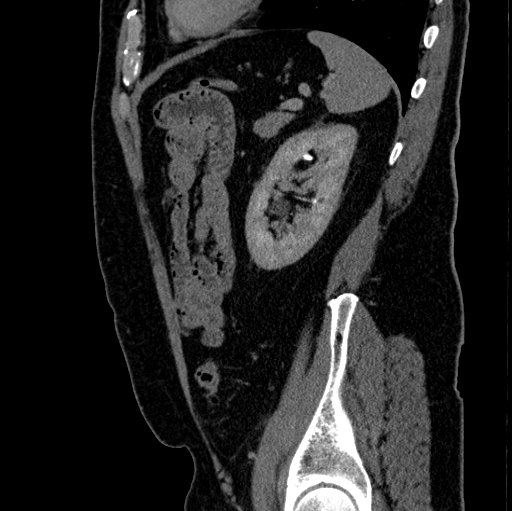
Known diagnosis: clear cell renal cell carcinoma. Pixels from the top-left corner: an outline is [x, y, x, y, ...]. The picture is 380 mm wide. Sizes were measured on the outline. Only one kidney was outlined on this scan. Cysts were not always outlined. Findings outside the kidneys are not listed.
The left kidney is seen (126 × 62 mm); outline [332, 123, 353, 125, 358, 135, 356, 147, 343, 183, 339, 205, 326, 228, 312, 247, 296, 261, 279, 270, 261, 269, 251, 258, 245, 224, 250, 196, 265, 167, 283, 141, 302, 130, 315, 125].
Sagittal reformat of a delayed-phase CT, soft-tissue window (W 450, L 110).